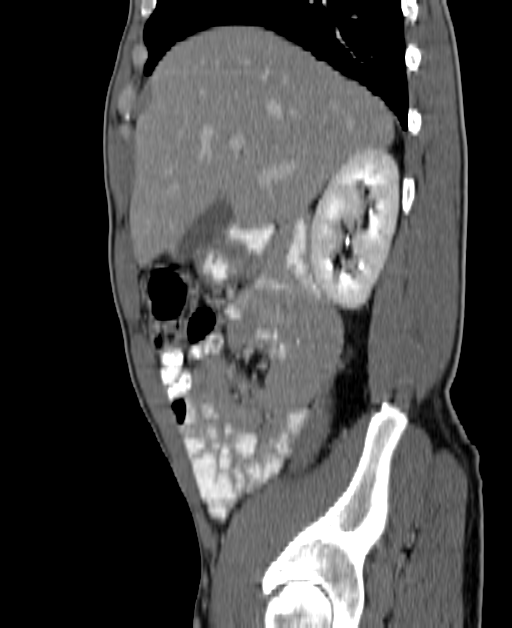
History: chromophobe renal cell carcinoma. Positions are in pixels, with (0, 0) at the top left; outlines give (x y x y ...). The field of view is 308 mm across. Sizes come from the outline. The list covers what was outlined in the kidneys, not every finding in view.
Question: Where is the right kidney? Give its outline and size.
Answer: Outline (387 150 393 156 399 175 398 217 388 257 367 303 360 308 342 308 327 297 314 277 309 245 315 206 332 176 354 151), 99 × 50 mm.
Contrast-enhanced CT, sagittal reformat, soft-tissue window (W 450, L 110).